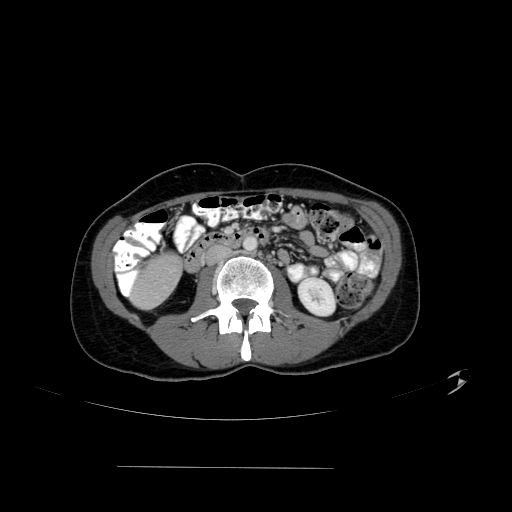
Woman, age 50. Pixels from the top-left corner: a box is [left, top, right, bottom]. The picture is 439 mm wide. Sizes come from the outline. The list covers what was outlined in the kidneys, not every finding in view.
FINDINGS: The left kidney is seen (39 × 30 mm, about 215 HU); box [297, 277, 335, 316].
Axial slice of a contrast-enhanced CT (venous phase), soft-tissue window (W 400, L 90).